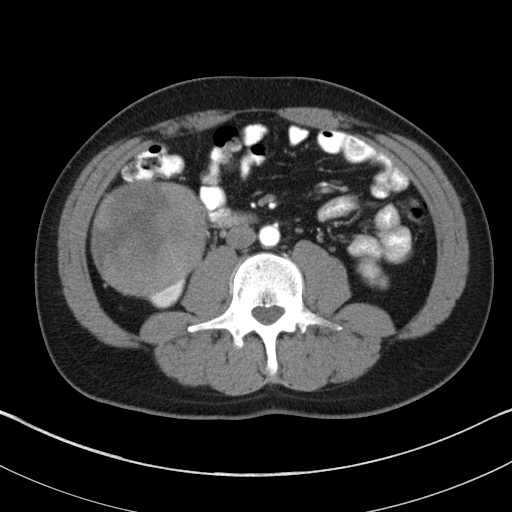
Picture 1: Axial slice of an arterial-phase CT, soft-tissue window (W 400, L 50).
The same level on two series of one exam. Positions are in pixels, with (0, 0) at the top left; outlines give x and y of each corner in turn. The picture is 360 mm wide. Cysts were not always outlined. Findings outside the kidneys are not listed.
[{"finding": "tumor in the right kidney", "details": "8.9 × 8.2 cm, mean 50 HU", "outline": "<outline>158 181 180 184 193 191 205 215 208 234 202 258 185 278 147 298 124 294 104 281 92 253 93 222 101 200 124 184</outline>"}, {"finding": "right kidney", "details": "averaging 150 HU", "outline": "<outline>185 279 185 284 179 298 172 305 161 308 152 304 147 299 150 296</outline>"}, {"finding": "left kidney", "details": "2.6 cm in long axis", "outline": "<outline>368 260 377 264 387 277 387 286 382 288 372 286 367 283 362 275 357 271 358 262</outline>"}]
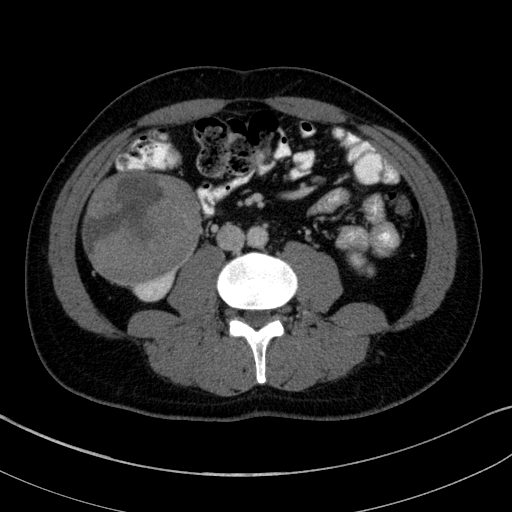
Picture 2: Axial slice of a contrast-enhanced CT (venous phase), soft-tissue window (W 450, L 110), mean of 3 thin slices.
[{"finding": "tumor in the right kidney", "details": "8.9 × 8.2 cm, mean 65 HU", "outline": "<outline>136 172 171 176 186 182 199 206 202 232 193 252 180 267 151 281 129 287 112 283 95 271 84 249 82 227 88 200 98 182 116 174</outline>"}, {"finding": "right kidney", "details": "about 180 HU", "outline": "<outline>178 268 171 289 164 298 157 301 141 301 129 288 151 282</outline>"}, {"finding": "left kidney", "details": "2.2 × 1.1 cm, about 85 HU", "outline": "<outline>355 253 364 256 373 267 373 274 369 276 359 273 350 265 348 260 348 255</outline>"}]
The tumor in the right kidney measures 50 HU on picture 1 (arterial phase) and 65 HU on picture 2 (venous phase).
Pathology of the tumor in the right kidney: chromophobe RCC.